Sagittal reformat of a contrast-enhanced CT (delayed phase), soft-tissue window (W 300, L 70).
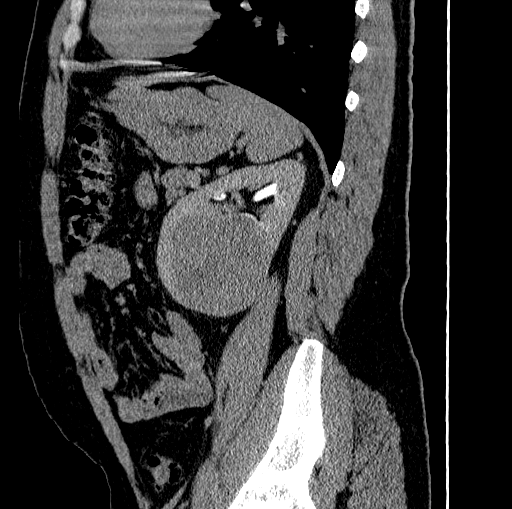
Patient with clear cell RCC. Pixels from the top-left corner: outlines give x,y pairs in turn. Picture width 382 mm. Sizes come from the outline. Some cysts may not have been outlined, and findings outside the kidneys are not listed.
FINDINGS:
1. The picture shows a tumor in the left kidney, 9.1 cm in long axis, mean 60 HU; outline (206,205,221,213,234,210,249,214,278,240,256,299,244,309,227,316,216,317,186,308,176,302,169,291,169,272,164,250,169,229,182,215).
2. Left kidney: mean 85 HU; outline (282,159,300,160,306,169,304,187,292,217,279,239,248,213,256,216,256,208,271,202,272,197,252,202,253,192,245,188,239,191,245,206,239,212,232,209,221,212,206,205,177,219,168,229,163,249,168,273,168,291,158,273,157,246,163,220,179,198,236,169).